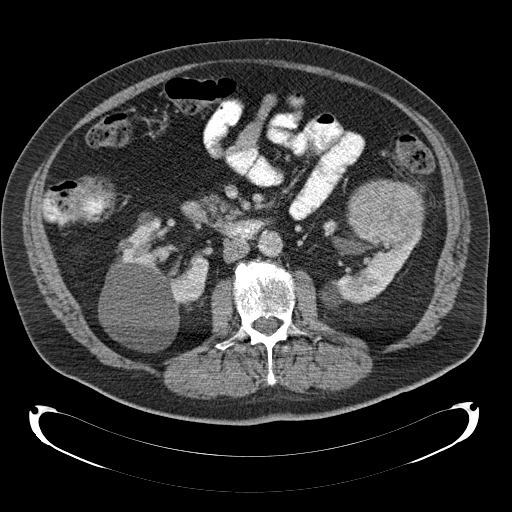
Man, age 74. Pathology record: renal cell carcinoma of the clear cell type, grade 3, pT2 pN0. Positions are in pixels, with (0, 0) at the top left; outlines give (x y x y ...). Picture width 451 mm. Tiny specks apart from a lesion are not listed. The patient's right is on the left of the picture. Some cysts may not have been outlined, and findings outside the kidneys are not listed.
Right renal cyst: 8.8 cm in long axis, mean 15 HU; outline (118 259 157 267 169 278 178 305 179 322 174 338 167 346 153 352 126 346 112 339 101 324 98 310 101 291 110 267). Right kidney (part 1 of 2): outline (156 217 160 220 161 227 167 227 169 230 163 239 155 238 150 249 171 244 177 249 172 251 166 260 155 266 126 261 120 258 122 250 133 246 127 238 140 224 149 226). Right kidney (part 2 of 2): 4.9 × 3.6 cm; outline (199 253 208 261 203 292 197 300 186 304 178 304 175 300 170 278 165 275 177 261 179 262 177 273 181 274 185 271 192 256). Edge of the cyst in the left kidney: 2.5 × 2.0 cm; outline (331 281 334 281 337 284 341 296 341 302 333 308 326 307 319 294 319 291 323 289 324 286). The left kidney is seen; outline (353 231 359 237 375 245 382 244 388 246 402 246 418 240 402 267 395 273 392 280 387 284 385 289 379 294 360 303 354 303 342 298 339 286 334 280 341 277 345 274 346 267 351 268 351 275 358 272 365 266 363 261 364 257 372 257 373 253 384 248 380 245 365 250 359 254 342 255 339 247 341 239 353 238 358 242 368 243 359 238 353 236). A tumor in the left kidney is seen (7.2 cm in long axis, averaging 80 HU); outline (378 179 405 182 415 187 421 193 425 207 421 236 401 245 375 244 359 237 347 219 347 202 350 196 364 183).
Axial slice of a contrast-enhanced CT (venous phase), soft-tissue window (W 400, L 40).